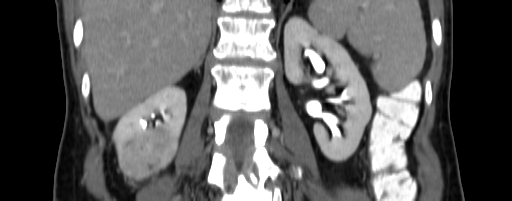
Contrast-enhanced CT, coronal reformat, soft-tissue window (W 450, L 110).
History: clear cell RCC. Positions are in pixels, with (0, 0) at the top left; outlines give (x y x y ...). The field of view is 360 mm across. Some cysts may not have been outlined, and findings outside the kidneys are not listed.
Right renal mass: 4.6 cm in long axis, about 140 HU; outline (150 128 162 128 168 130 175 137 177 146 171 161 165 168 141 181 136 181 125 176 119 170 119 150 128 139). The picture shows the right kidney, averaging 195 HU; outline (177 86 182 88 187 99 187 109 178 140 168 129 150 127 128 139 120 147 117 157 112 134 117 119 162 88). The left kidney is seen; outline (290 17 301 17 320 33 339 43 365 81 371 105 370 117 353 153 339 162 324 155 314 134 315 122 322 121 314 117 312 110 316 99 321 101 324 110 338 114 332 103 325 99 330 94 311 87 307 82 296 85 286 76 284 31).